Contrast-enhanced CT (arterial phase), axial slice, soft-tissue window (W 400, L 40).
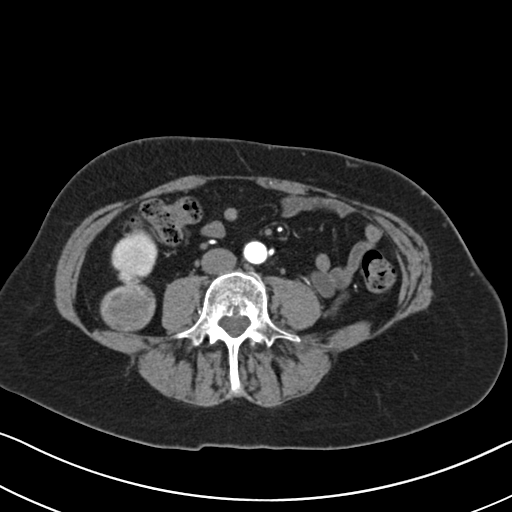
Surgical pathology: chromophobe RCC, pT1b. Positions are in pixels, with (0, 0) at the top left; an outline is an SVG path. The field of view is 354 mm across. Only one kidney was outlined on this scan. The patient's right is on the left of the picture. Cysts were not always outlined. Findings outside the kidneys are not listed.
The picture shows a tumor in the right kidney, 3.9 × 3.4 cm, averaging 50 HU; outline M128 281H138L149 287L155 300L150 321L142 328L128 332L110 328L101 314L100 307L103 296L115 287Z. Right kidney: 3.9 × 3.1 cm, mean 130 HU; outline M143 230L151 234L156 245L155 263L151 272L140 281L129 280L124 283L118 278L117 272L112 265L113 248L125 233Z.